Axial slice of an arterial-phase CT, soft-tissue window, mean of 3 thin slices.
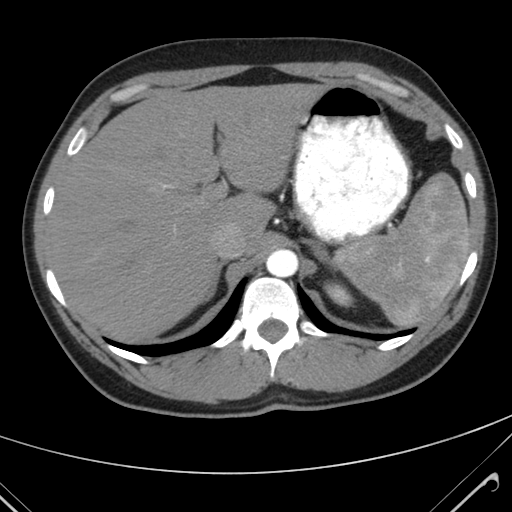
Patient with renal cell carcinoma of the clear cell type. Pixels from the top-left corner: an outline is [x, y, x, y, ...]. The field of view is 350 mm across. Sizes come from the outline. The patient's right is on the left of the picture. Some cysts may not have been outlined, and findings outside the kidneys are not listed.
FINDINGS: Left kidney: 2.2 × 1.2 cm; outline [334, 283, 341, 285, 351, 296, 352, 300, 351, 303, 348, 305, 342, 305, 333, 301, 325, 287, 326, 284].